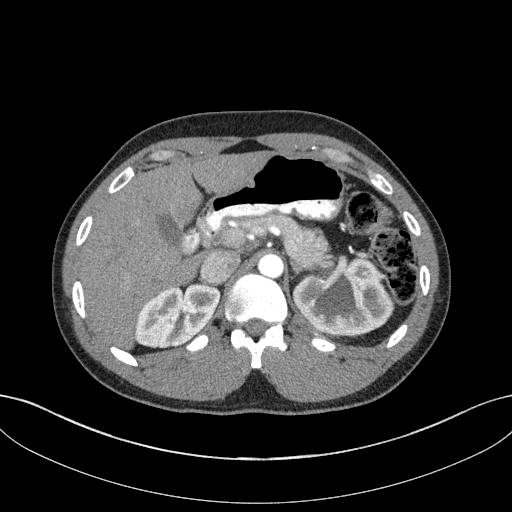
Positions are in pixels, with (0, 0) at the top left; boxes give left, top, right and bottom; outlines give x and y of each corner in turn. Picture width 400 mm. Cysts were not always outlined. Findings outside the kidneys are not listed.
- Right kidney: 76 × 43 mm; <outline>194 284 218 289 220 296 210 318 184 343 177 346 151 347 137 342 135 330 138 315 143 305 161 292 174 287 184 292</outline>
- Outer part of the left renal mass: 8 × 6 mm; <box>323 268 331 275</box>
- Left kidney: 80 mm in long axis; <outline>357 256 369 259 383 275 382 282 394 303 388 319 368 332 351 336 334 335 317 329 296 304 293 296 295 287 305 276 327 276</outline>
Axial slice of an arterial-phase CT, soft-tissue window.